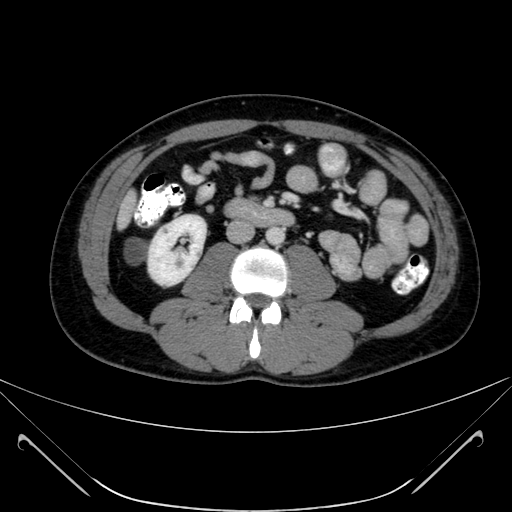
Picture 1: Axial slice of a contrast-enhanced CT (venous phase), soft-tissue window.
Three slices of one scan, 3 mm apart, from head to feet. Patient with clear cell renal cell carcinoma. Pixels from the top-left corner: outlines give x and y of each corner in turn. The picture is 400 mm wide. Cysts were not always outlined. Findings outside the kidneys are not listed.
The picture shows the right kidney, 64 × 42 mm; <outline>186 213 197 214 204 218 206 225 202 254 201 251 197 252 197 255 200 257 189 275 179 283 164 288 156 284 147 272 145 260 149 250 147 243 157 228</outline>.
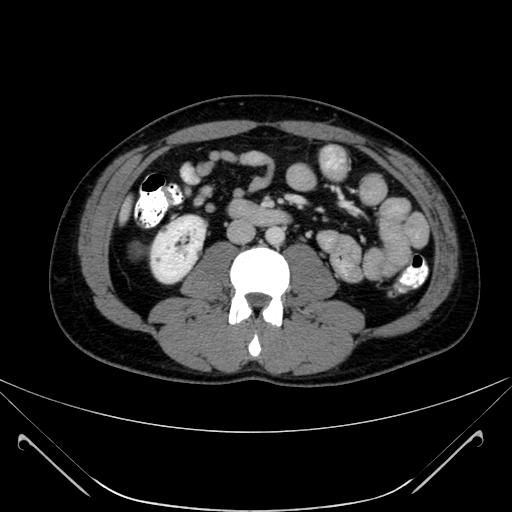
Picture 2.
The right kidney is seen (61 × 38 mm); <outline>185 214 194 214 204 218 206 223 202 250 196 252 199 257 191 269 179 281 172 284 157 281 151 271 147 252 160 229 165 231 167 228 164 225</outline>.
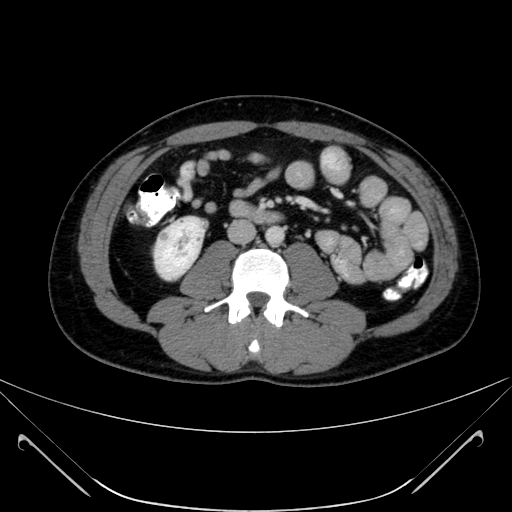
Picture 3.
The right kidney is seen (58 mm in long axis); <outline>183 216 203 218 202 227 206 228 197 258 178 279 168 281 161 279 154 267 152 250 157 237 161 241 167 238 168 233 162 229</outline>.